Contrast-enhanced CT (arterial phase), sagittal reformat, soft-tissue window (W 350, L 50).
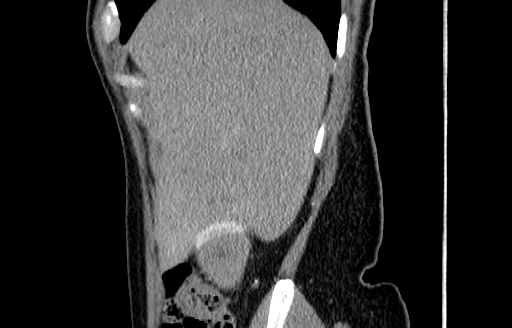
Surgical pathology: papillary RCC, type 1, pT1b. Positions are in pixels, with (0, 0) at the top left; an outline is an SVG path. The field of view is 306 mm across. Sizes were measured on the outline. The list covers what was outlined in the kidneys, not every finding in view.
- Right kidney: averaging 145 HU; outline M218 221H237L245 228L250 243L240 232L229 231L226 228L222 227L204 236L196 249L193 242L198 232Z
- Mass in the lower pole of the right kidney: 38 × 33 mm, mean 60 HU; outline M222 228L244 234L250 245L242 277L235 289L218 287L206 279L196 257L197 247L204 236Z